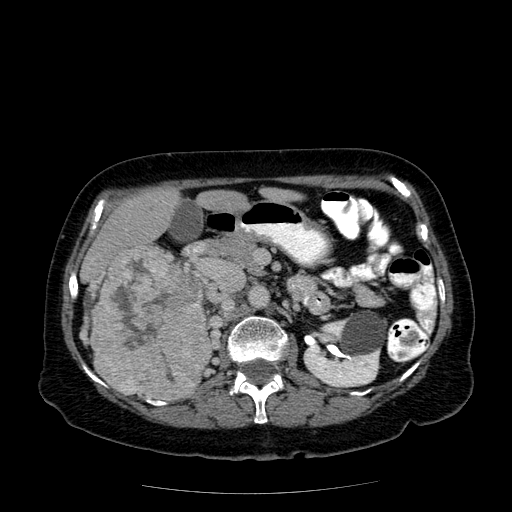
Picture 1: Contrast-enhanced CT (delayed phase), axial slice, soft-tissue window (W 400, L 90).
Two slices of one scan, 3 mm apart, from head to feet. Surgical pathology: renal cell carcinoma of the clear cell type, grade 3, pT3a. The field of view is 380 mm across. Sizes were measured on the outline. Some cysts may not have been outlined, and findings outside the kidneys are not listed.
A right renal mass is seen (120 mm in long axis, averaging 120 HU). The picture shows the left kidney, averaging 200 HU. The picture shows a left renal cyst, 39 × 33 mm, averaging 20 HU.
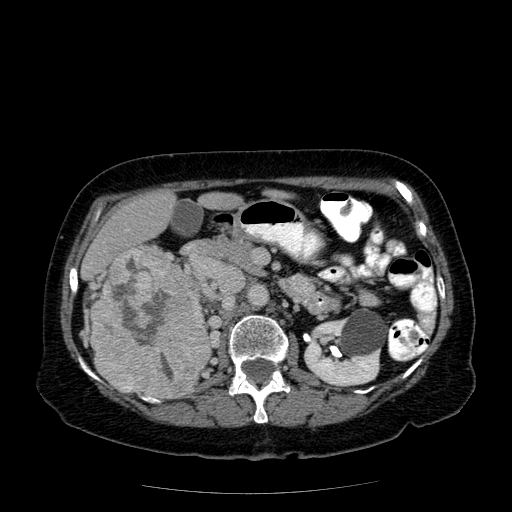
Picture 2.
Right renal mass: 118 × 89 mm, mean 120 HU. The left kidney is seen (about 190 HU). A left renal cyst is seen (39 mm in long axis, averaging 20 HU).